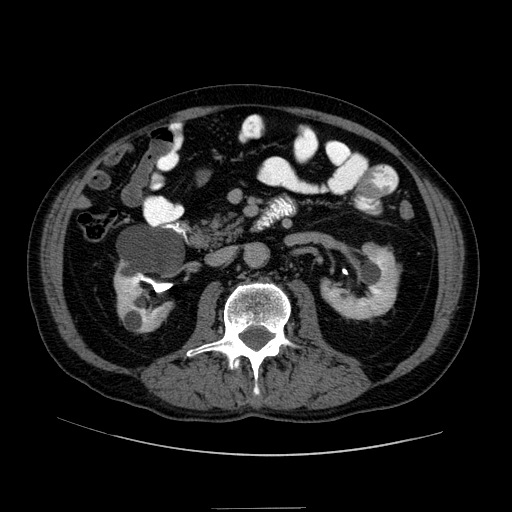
Picture 1: Axial slice of a contrast-enhanced CT, soft-tissue window (W 450, L 110).
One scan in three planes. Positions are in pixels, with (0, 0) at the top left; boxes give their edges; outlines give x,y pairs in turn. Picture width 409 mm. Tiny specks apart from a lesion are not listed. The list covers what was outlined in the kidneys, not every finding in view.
Cyst in the middle part of the right kidney (no. 1): 17 × 15 mm, about 15 HU; outline (131,310,139,312,142,318,142,324,140,329,137,330,127,329,123,321,124,316). The right kidney is seen; outline (119,259,125,264,118,270,123,277,135,273,157,278,174,276,168,279,174,284,164,296,166,300,173,300,174,306,155,330,144,333,133,331,140,329,143,323,141,314,134,310,124,315,124,325,116,313,113,278). A cyst in the middle part of the right kidney (no. 2) is seen (58 × 49 mm, averaging 20 HU); outline (138,224,176,231,182,238,184,250,180,270,171,276,160,276,154,272,121,275,119,270,126,264,116,248,120,232). The picture shows the left kidney (part 1 of 3), 6 × 3 mm; box (left=330, top=267, right=333, bottom=274). The left kidney (part 2 of 3) is seen (8 × 5 mm); box (left=341, top=267, right=348, bottom=275). Left kidney (part 3 of 3): outline (371,241,391,247,402,269,396,298,387,312,371,319,346,318,322,299,320,282,325,277,343,282,343,287,347,280,351,280,352,290,358,296,363,294,366,285,362,282,356,285,357,274,347,261,347,255,352,254,360,260,361,280,366,285,375,285,380,279,381,269,374,263,364,262,365,257,359,252,361,246). Cyst in the middle part of the left kidney: 20 × 17 mm, averaging 20 HU; outline (365,262,370,262,376,264,380,269,379,279,375,284,366,284,361,279,360,269,361,266).
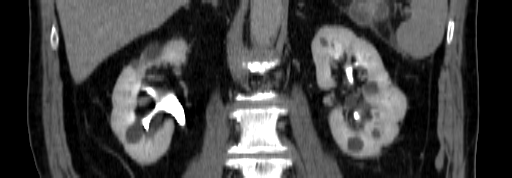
Picture 2: Contrast-enhanced CT, coronal reformat, soft-tissue window (W 450, L 110).
Cyst in the lower pole of the right kidney: 17 × 14 mm, about 15 HU; outline (129,125,139,125,143,131,141,139,137,143,129,143,126,140,126,129). The picture shows the right kidney, outline (179,37,189,46,185,64,180,66,181,73,177,76,169,65,164,68,152,68,151,70,163,77,160,80,149,83,152,87,165,87,174,91,177,101,173,119,174,130,167,152,158,161,142,165,133,161,112,130,109,120,113,88,118,74,131,60,139,58,143,51,144,58,147,62,153,62,161,55,162,47,166,41). Edge of the right renal cyst: 16 × 13 mm; outline (150,44,156,44,161,48,161,54,158,58,154,60,153,61,147,61,144,58,143,55,144,50). Outer part of the left renal mass: 8 × 6 mm; box (left=320, top=38, right=327, bottom=46). The picture shows the left kidney, outline (323,25,343,25,369,41,377,50,393,83,407,97,406,113,399,123,398,136,390,145,383,147,375,158,355,158,347,155,333,139,328,120,331,91,321,89,316,83,311,48,315,32). The picture shows a cyst in the middle part of the left kidney, 14 × 11 mm, about 25 HU; outline (367,81,374,81,377,84,378,92,365,93,362,90,362,85). Left renal cyst: 8 × 6 mm; box (left=372, top=128, right=379, bottom=136).
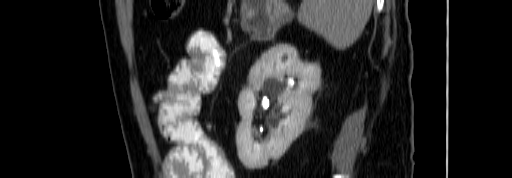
Picture 3: Contrast-enhanced CT, sagittal reformat, soft-tissue window (W 450, L 110).
The picture shows a cyst in the middle part of the left kidney, 19 mm in long axis, averaging 15 HU; outline (266,78,276,78,283,82,284,90,277,96,268,96,262,90,263,82). The left kidney is seen (106 × 61 mm); outline (274,44,292,44,299,50,301,58,319,63,322,82,315,91,311,115,305,130,277,161,271,161,262,168,247,168,239,161,236,146,236,129,240,120,239,91,246,83,249,69,263,50).
Over the whole scan the cyst in the middle part of the left kidney measures 20 × 17 × 15 mm (long axis, short axis, height), about 2.9 mL.